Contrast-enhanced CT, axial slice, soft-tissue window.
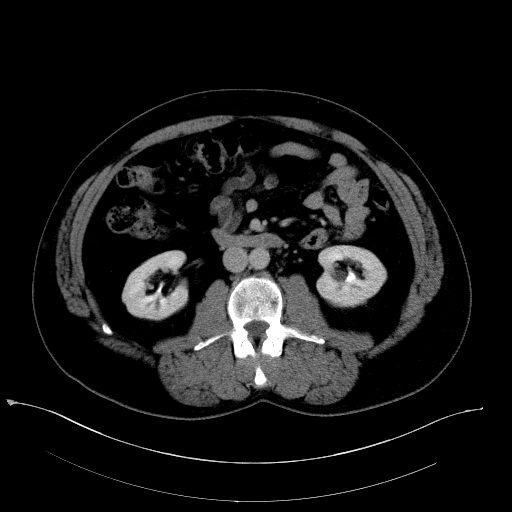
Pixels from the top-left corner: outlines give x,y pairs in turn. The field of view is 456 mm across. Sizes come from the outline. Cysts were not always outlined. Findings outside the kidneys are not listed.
The picture shows the right kidney, 7.4 × 5.5 cm; outline (177,249,183,251,186,258,178,275,159,271,151,279,153,289,146,291,149,294,155,290,161,280,165,283,162,294,166,295,174,283,185,278,188,284,186,305,160,320,136,317,127,311,121,294,131,270,164,251). Left kidney: 6.5 × 5.8 cm; outline (344,244,367,249,375,254,386,268,386,280,375,295,364,304,351,307,332,306,319,295,316,287,316,282,323,272,323,267,318,261,318,254,323,248).